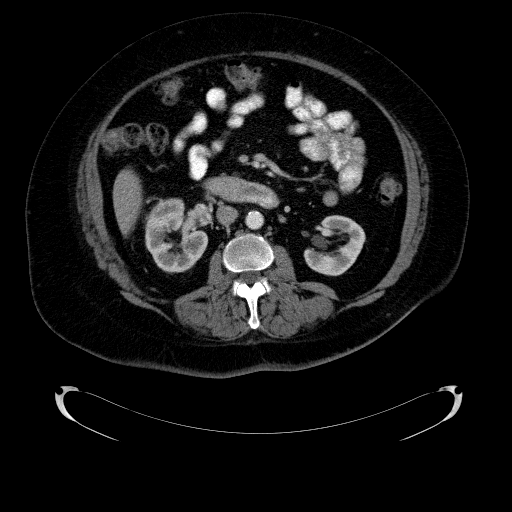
Axial slice of a contrast-enhanced CT, soft-tissue window (W 400, L 90).
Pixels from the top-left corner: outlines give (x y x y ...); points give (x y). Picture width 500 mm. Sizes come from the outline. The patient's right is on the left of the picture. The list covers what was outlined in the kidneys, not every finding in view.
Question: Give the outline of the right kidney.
Answer: Outline (161 199 182 199 184 213 193 214 197 229 204 231 207 237 201 256 190 268 181 272 161 269 145 245 146 219 152 207), 74 × 59 mm.
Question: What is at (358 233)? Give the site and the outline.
Answer: Left kidney; outline (332 215 348 217 362 227 365 235 355 262 337 275 311 269 303 255 308 247 329 253 346 243 349 238 346 234 337 232 324 237 325 243 319 245 313 243 313 237 322 235 318 228 321 221).